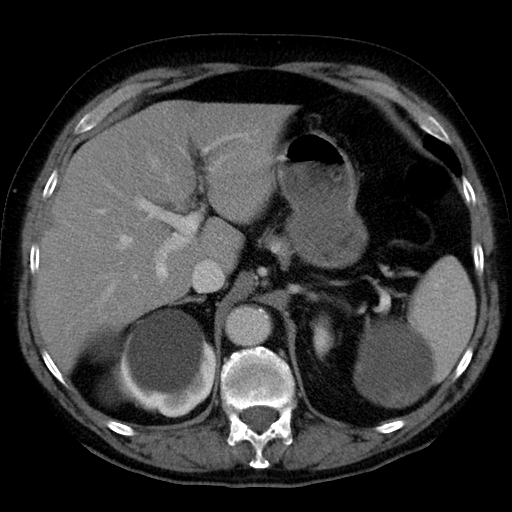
Picture 1: Contrast-enhanced CT (venous phase), axial slice, soft-tissue window (W 450, L 110).
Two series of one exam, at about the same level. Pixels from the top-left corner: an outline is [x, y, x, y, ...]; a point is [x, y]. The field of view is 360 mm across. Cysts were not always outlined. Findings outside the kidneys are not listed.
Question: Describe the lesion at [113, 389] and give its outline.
Answer: Right renal cyst (part 1 of 2), 2.2 × 2.0 cm; outline [114, 374, 121, 382, 126, 397, 125, 399, 109, 404, 102, 401, 100, 398, 99, 385, 108, 376].
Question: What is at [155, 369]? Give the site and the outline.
Answer: Right renal cyst (part 2 of 2), 8.5 cm in long axis, mean 15 HU; outline [165, 309, 180, 310, 193, 318, 204, 338, 203, 354, 196, 377, 185, 390, 173, 394, 144, 390, 136, 385, 131, 378, 125, 351, 117, 361, 100, 361, 84, 350, 85, 338, 102, 326, 110, 327, 125, 338, 136, 322].
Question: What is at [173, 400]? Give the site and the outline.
Answer: Right kidney, averaging 170 HU; outline [204, 340, 210, 344, 215, 357, 213, 380, 208, 397, 189, 413, 176, 417, 145, 410, 126, 399, 121, 382, 112, 373, 116, 362, 125, 352, 130, 378, 136, 385, 144, 391, 173, 395, 186, 390, 197, 377, 204, 354].
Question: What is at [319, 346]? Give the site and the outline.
Answer: Left kidney, 3.0 × 1.5 cm; outline [321, 316, 325, 316, 329, 319, 334, 338, 332, 347, 323, 356, 320, 357, 315, 351, 312, 337, 314, 336, 314, 325, 317, 318].
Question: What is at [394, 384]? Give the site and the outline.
Answer: Left renal mass, 6.5 cm in long axis, averaging 35 HU; outline [393, 319, 405, 322, 425, 340, 430, 349, 433, 363, 432, 383, 426, 394, 410, 404, 397, 407, 375, 403, 360, 393, 354, 383, 360, 339, 366, 325, 371, 321].
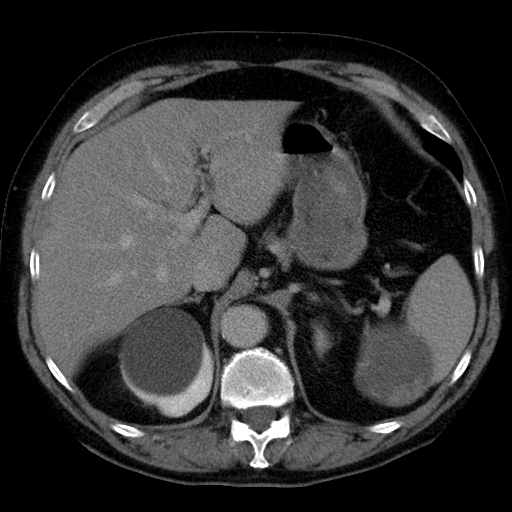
Picture 2: Delayed-phase CT, axial slice, soft-tissue window (W 450, L 110).
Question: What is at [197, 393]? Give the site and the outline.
Answer: Right kidney, mean 190 HU; outline [205, 343, 210, 351, 213, 368, 209, 393, 192, 411, 178, 417, 163, 415, 156, 407, 145, 404, 125, 386, 119, 366, 128, 382, 147, 395, 176, 396, 186, 390, 195, 378, 203, 364].
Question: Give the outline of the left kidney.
Answer: Outline [319, 324, 329, 333, 331, 341, 331, 346, 321, 354, 318, 354, 316, 352, 314, 342, 315, 327], 2.2 cm in long axis, mean 65 HU.
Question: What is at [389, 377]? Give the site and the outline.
Answer: Left renal mass, 6.2 × 5.8 cm, about 40 HU; outline [403, 320, 413, 333, 427, 343, 433, 360, 435, 380, 414, 401, 389, 405, 364, 395, 357, 388, 354, 376, 359, 349, 368, 327, 386, 321, 398, 323].
Mean attenuation of the left renal mass: 35 HU on picture 1 (venous phase) and 40 HU on picture 2 (delayed phase).
Pathology of the left renal mass: papillary RCC.